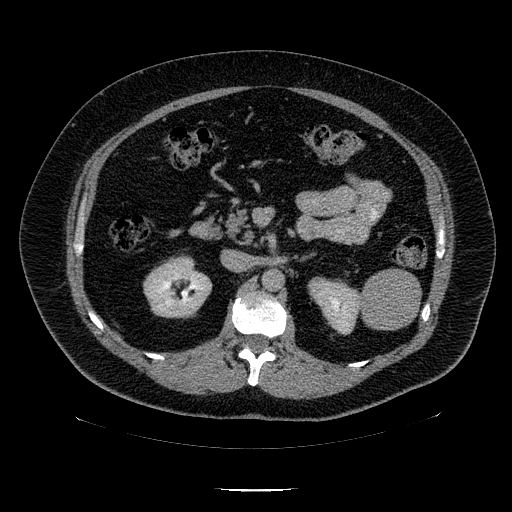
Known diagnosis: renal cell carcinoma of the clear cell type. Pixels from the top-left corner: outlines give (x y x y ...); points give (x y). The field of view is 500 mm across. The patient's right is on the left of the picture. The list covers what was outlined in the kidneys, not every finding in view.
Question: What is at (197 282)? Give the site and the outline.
Answer: Right kidney, 6.8 × 6.2 cm, averaging 110 HU; outline (182 254 191 256 195 262 195 269 210 279 212 285 210 293 193 316 175 318 154 315 143 291 145 276 169 257).
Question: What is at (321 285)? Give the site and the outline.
Answer: Edge of the tumor in the upper pole of the left kidney, 2.5 cm in long axis; outline (317 276 326 278 329 282 328 289 326 292 314 299 311 298 307 288 308 282 312 277).
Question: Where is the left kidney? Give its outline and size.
Answer: Outline (329 280 340 280 359 291 361 298 355 326 349 334 340 334 329 326 319 306 312 299 326 292), 5.7 × 4.2 cm, averaging 110 HU.
Axial slice of a contrast-enhanced CT, soft-tissue window (W 360, L 60).